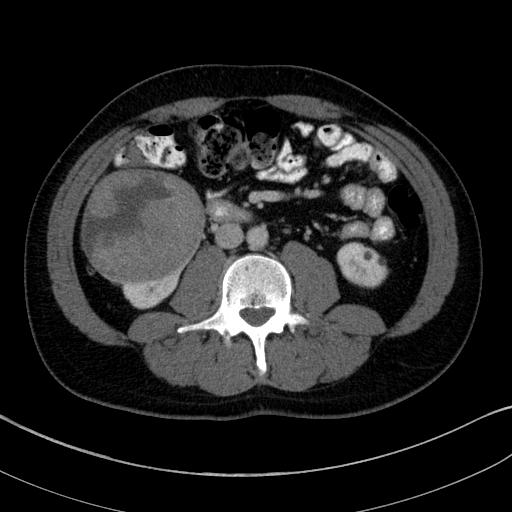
Venous-phase CT, axial slice, soft-tissue window (W 450, L 110), mean of 3 thin slices.
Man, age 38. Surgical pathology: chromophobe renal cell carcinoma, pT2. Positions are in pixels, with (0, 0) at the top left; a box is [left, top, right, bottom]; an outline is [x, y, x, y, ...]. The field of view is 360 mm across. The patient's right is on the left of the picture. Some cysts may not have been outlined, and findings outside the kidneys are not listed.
- Right renal mass: 91 mm in long axis, averaging 65 HU; outline [120, 170, 152, 170, 177, 176, 190, 184, 203, 206, 205, 218, 203, 237, 185, 266, 159, 281, 119, 285, 95, 270, 82, 249, 81, 226, 87, 200, 97, 182, 104, 176]
- Right kidney: mean 170 HU; outline [183, 267, 174, 291, 155, 306, 139, 308, 132, 306, 125, 298, 120, 286, 159, 282]
- Left kidney: 38 × 28 mm, about 170 HU; outline [353, 242, 372, 248, 380, 255, 378, 262, 380, 266, 385, 264, 387, 271, 379, 285, 372, 287, 358, 285, 344, 276, 337, 259, 337, 254, 342, 245]
- Left renal cyst (no. 1): 7 mm in long axis; box [364, 251, 371, 260]
- Left renal cyst (no. 2): 7 × 5 mm; box [378, 257, 385, 265]